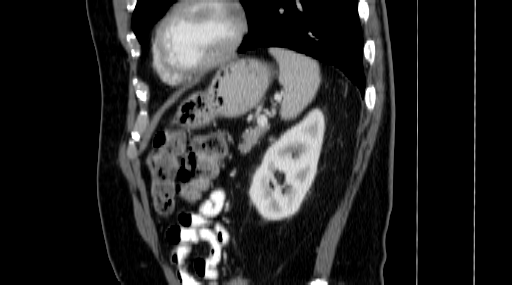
Sagittal reformat of a contrast-enhanced CT, soft-tissue window (W 400, L 90).
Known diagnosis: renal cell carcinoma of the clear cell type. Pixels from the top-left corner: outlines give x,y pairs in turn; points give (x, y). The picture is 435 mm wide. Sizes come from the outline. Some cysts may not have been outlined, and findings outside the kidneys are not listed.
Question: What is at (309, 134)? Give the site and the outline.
Answer: Left kidney; outline (312,109,320,109,324,119,324,130,312,184,292,216,284,219,264,219,248,193,254,171,270,144).